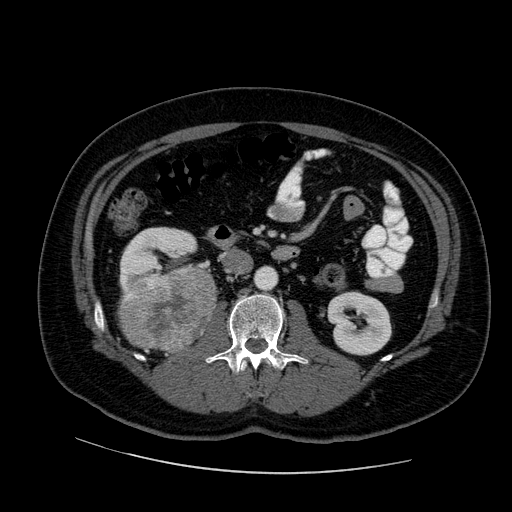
Contrast-enhanced CT, axial slice, soft-tissue window (W 450, L 110).
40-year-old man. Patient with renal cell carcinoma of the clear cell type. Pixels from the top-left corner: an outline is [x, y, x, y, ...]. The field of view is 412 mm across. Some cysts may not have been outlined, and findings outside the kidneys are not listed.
| Finding | Details | Position |
|---|---|---|
| Right kidney | 74 × 42 mm | outline [149, 227, 174, 227, 195, 236, 198, 249, 189, 256, 191, 261, 200, 263, 200, 267, 192, 265, 162, 274, 145, 275, 131, 282, 122, 292, 119, 283, 119, 262, 124, 247, 135, 234] |
| Region outlined for the mass in the right kidney | – | outline [193, 266, 205, 269, 212, 274, 217, 293, 211, 318, 202, 335, 184, 349, 172, 353, 159, 349, 142, 349, 133, 346, 122, 334, 117, 320, 117, 307, 121, 295, 132, 282, 145, 276, 161, 275] |
| Left kidney | 57 mm in long axis, about 180 HU | outline [357, 292, 382, 303, 390, 321, 390, 337, 382, 348, 362, 355, 350, 353, 336, 345, 333, 334, 335, 324, 329, 322, 327, 311, 330, 300, 336, 295] |